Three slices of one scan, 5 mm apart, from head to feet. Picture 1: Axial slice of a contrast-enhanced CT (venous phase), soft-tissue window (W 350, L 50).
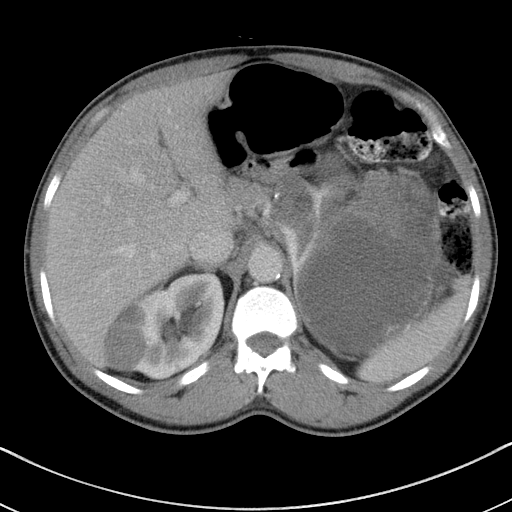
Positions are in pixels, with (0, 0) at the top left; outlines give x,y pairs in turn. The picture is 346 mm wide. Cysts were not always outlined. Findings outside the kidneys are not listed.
FINDINGS:
1. The picture shows the right kidney, 8.5 cm in long axis; outline (208,273,218,277,224,305,220,329,210,350,185,369,163,379,152,379,135,371,148,349,144,312,135,302,182,275).
2. Left kidney: outline (281,230,288,230,297,234,309,233,311,234,303,259,294,272,290,256,286,251).
3. A tumor in the left kidney is seen (13.6 × 13.2 cm); outline (381,168,389,172,406,171,420,176,430,190,432,202,436,200,436,214,441,232,441,250,446,261,453,269,453,274,443,293,436,296,422,317,408,323,391,339,361,357,335,352,318,342,308,331,298,310,293,277,303,259,312,234,281,229,269,215,274,186,287,175,302,176,307,181,322,188,330,186,336,189,342,200,345,191,367,171).
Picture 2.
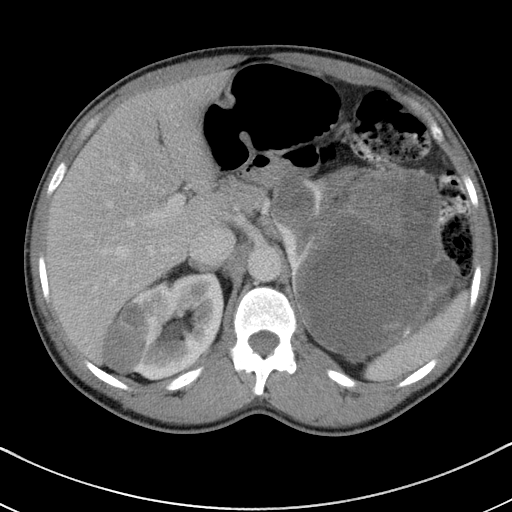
FINDINGS:
1. Right kidney: 8.6 × 6.1 cm; outline (189,274,214,274,220,283,223,308,218,332,208,349,187,369,162,379,151,380,133,372,141,361,150,330,147,313,138,304,128,302,146,288,161,282,172,282).
2. Left kidney: outline (275,224,294,234,306,233,309,234,309,241,302,258,293,274,284,249,282,236).
3. The picture shows a tumor in the left kidney, 14.1 × 13.8 cm; outline (391,163,407,169,423,170,433,176,438,192,443,200,440,218,442,248,457,267,457,275,450,296,441,309,402,340,363,360,346,359,315,341,301,319,293,290,292,277,302,258,310,241,310,234,294,233,273,222,270,213,272,191,280,179,290,174,313,181,332,176,341,188,352,180,356,171,374,168,377,165).
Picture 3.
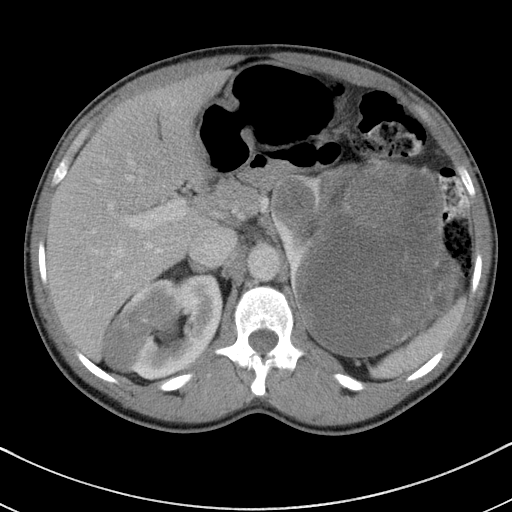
FINDINGS:
1. The right kidney is seen; outline (191,275,212,275,219,285,222,308,218,326,203,352,184,369,158,379,145,379,133,372,147,342,151,328,167,330,178,320,179,306,173,294,162,287,151,291,139,309,118,315,124,304,142,286,156,280,168,279,177,282).
2. The left kidney (part 1 of 2) is seen; outline (273,220,292,232,311,229,291,279,290,264).
3. The picture shows the left kidney (part 2 of 2), outline (300,175,319,175,322,185,322,194,314,184,301,178).
4. A tumor in the left kidney is seen (14.4 × 13.9 cm); outline (385,160,425,168,434,173,438,187,444,193,442,241,447,253,458,264,462,273,461,284,454,300,447,310,423,329,390,350,374,356,352,357,326,349,307,331,298,313,292,288,293,274,299,263,312,229,292,231,273,219,271,200,275,185,288,175,298,175,314,184,322,194,325,186,321,182,320,175,331,172,351,175,357,166,367,161).
IMPRESSION: Tissue diagnosis of the tumor in the left kidney: papillary renal cell carcinoma.